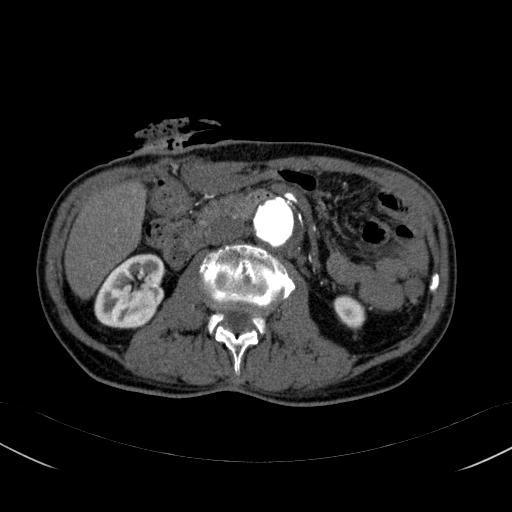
Picture 1: Axial slice of an arterial-phase CT, soft-tissue window, mean of 3 thin slices.
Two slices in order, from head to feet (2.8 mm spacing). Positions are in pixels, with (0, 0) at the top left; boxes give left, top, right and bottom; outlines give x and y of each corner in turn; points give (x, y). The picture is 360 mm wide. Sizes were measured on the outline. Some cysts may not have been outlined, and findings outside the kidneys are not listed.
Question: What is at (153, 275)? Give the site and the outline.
Answer: Right kidney, 62 × 43 mm; <outline>142 254 156 255 162 261 164 269 160 285 163 296 154 316 145 324 134 327 114 327 100 323 95 315 94 304 99 289 109 273 119 263 132 256</outline>.
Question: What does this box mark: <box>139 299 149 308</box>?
Answer: Outer part of the region outlined for the mass in the right kidney.
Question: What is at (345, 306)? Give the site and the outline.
Answer: Left kidney, 28 × 20 mm; <outline>349 295 362 304 365 308 366 317 361 327 358 329 352 329 340 322 335 313 333 302 337 296</outline>.
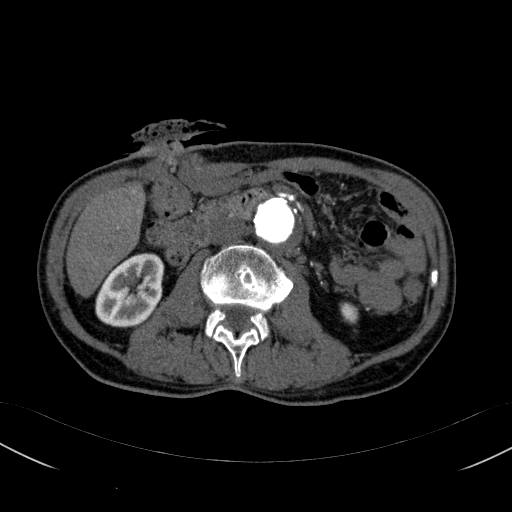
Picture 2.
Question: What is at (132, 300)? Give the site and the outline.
Answer: Right kidney, 61 × 40 mm; <outline>147 253 159 256 163 265 161 297 146 319 130 326 114 326 100 321 96 315 95 303 108 274 131 256</outline>.
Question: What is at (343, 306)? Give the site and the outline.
Answer: Left kidney, 17 × 12 mm; <outline>344 302 350 303 356 306 357 309 357 318 353 323 344 320 341 315 340 305</outline>.